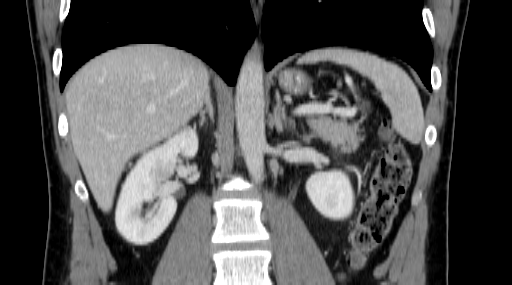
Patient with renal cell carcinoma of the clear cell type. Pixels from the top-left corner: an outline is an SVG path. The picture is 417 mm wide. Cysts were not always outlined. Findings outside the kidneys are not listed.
- Right kidney: outline M183 129H194L198 142L196 152L192 158L184 160L170 179L177 198L174 216L155 241L147 244H131L120 235L114 220L123 181L143 154Z
- Left kidney: 46 × 36 mm, about 175 HU; outline M331 169H335L346 175L353 194L352 207L348 216L341 220H332L323 216L310 200L306 188L310 175L315 172H328Z
Coronal reformat of a contrast-enhanced CT, soft-tissue window (W 360, L 60).